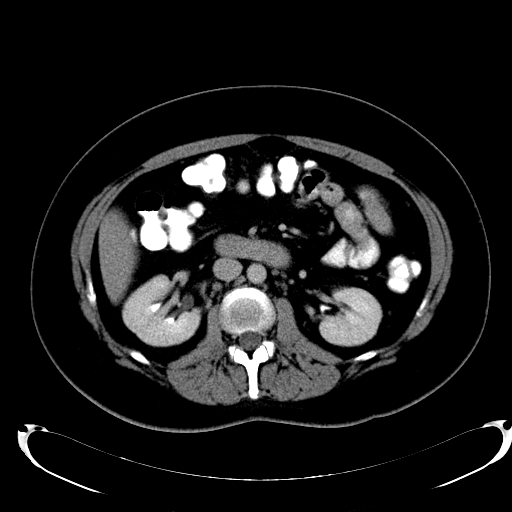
Picture 1: Axial slice of a contrast-enhanced CT, soft-tissue window (W 300, L 70).
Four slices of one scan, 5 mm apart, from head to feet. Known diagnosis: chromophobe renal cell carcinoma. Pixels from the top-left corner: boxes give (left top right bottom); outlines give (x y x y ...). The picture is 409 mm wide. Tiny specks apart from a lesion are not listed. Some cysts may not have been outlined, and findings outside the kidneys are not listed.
Right kidney: 64 mm in long axis; outline (160 274 175 279 180 299 185 295 189 296 193 306 200 311 199 324 192 336 176 345 146 344 125 326 122 318 123 303 131 292). The picture shows the left kidney (part 1 of 2), box (325 306 330 310). The picture shows the left kidney (part 2 of 2), 53 mm in long axis, mean 125 HU; outline (360 288 373 295 380 306 381 317 375 334 360 345 332 344 320 333 319 324 323 313 334 315 339 311 338 306 327 301 335 289).
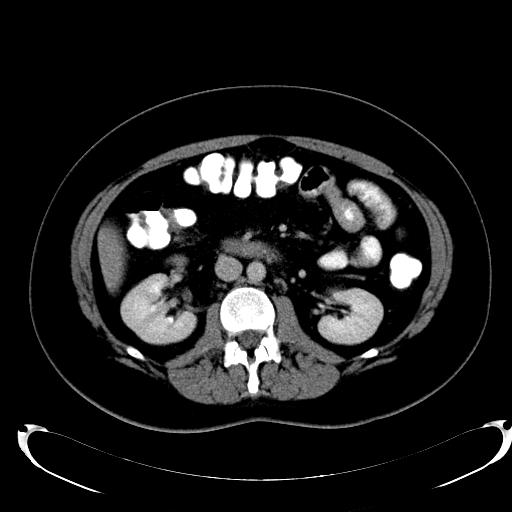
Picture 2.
The picture shows the right kidney, outline (181 255 185 258 185 263 177 273 177 281 171 288 163 291 168 295 168 300 176 295 178 301 176 307 179 309 185 302 181 294 183 292 186 293 196 316 195 326 189 336 177 342 159 345 147 343 123 322 120 313 121 301 133 285 149 275 156 273 169 274 175 268 170 259). Left kidney: 55 mm in long axis, about 135 HU; outline (360 288 379 300 383 314 373 335 359 343 341 344 331 342 319 333 317 325 321 315 334 314 341 318 343 315 341 309 348 309 346 305 336 303 325 309 325 299 331 289).
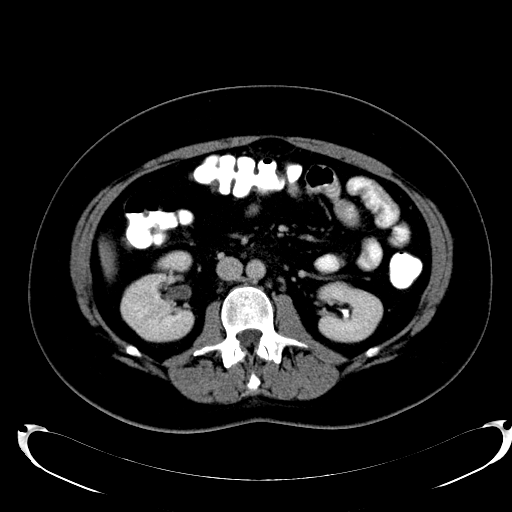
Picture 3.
The picture shows the right kidney, 78 mm in long axis; outline (176 251 185 252 190 255 191 264 182 272 182 280 173 284 183 285 188 295 186 299 177 300 176 305 188 303 194 318 192 328 176 340 147 341 128 326 120 313 124 291 134 281 156 271 156 264 163 255). The left kidney is seen (56 × 48 mm, mean 125 HU); outline (341 282 375 296 381 303 382 313 375 329 366 338 354 342 335 341 323 335 318 327 321 309 325 308 340 317 339 308 348 306 346 303 331 305 322 303 317 296 320 287).
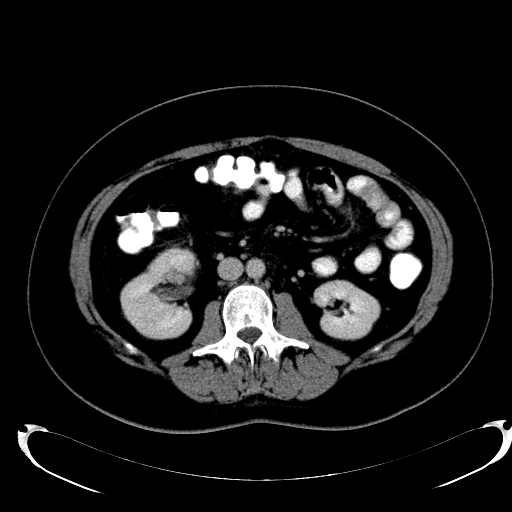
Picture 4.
The picture shows the right kidney, 78 mm in long axis; outline (175 247 189 250 195 259 191 253 185 254 189 269 183 279 187 282 188 293 176 302 181 305 187 302 192 321 188 330 174 338 148 338 135 330 124 317 120 292 124 285 144 271 163 250). The outer part of the right renal mass is seen (23 × 7 mm); outline (186 253 192 254 195 262 192 279 188 281 185 281 184 279 190 269 188 264 188 256 185 254). Left kidney: 56 × 45 mm, mean 130 HU; outline (334 280 343 280 376 299 380 310 371 330 355 339 336 338 322 330 320 319 323 309 313 299 318 286).